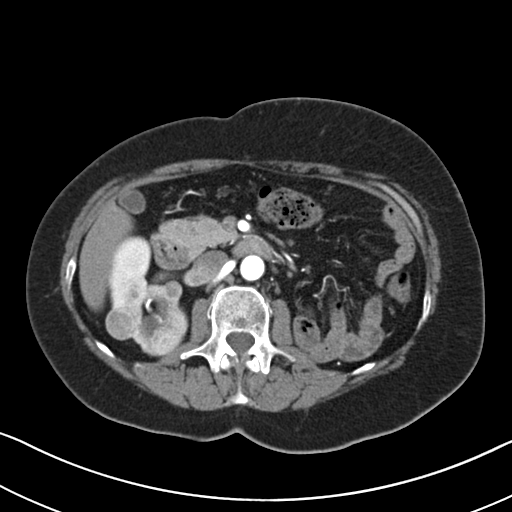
Picture 1: Axial slice of a contrast-enhanced CT (arterial phase), soft-tissue window (W 400, L 40).
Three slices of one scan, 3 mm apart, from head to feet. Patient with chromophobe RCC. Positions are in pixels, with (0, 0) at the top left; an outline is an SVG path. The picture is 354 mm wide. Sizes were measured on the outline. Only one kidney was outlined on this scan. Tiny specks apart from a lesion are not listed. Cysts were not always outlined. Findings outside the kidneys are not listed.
The picture shows the right kidney, outline M129 236H142L149 242L151 257L148 271L145 275L147 281L152 282L155 275L161 273L164 275L162 282L174 280L181 287L178 303L187 320L183 317L169 315L162 321L159 327L153 330L149 338L148 348L151 354L157 355L159 352L169 351L163 355H150L145 353L131 337L138 332L140 328V318L136 310L127 305L111 309L108 279L110 277L113 254L119 243Z.
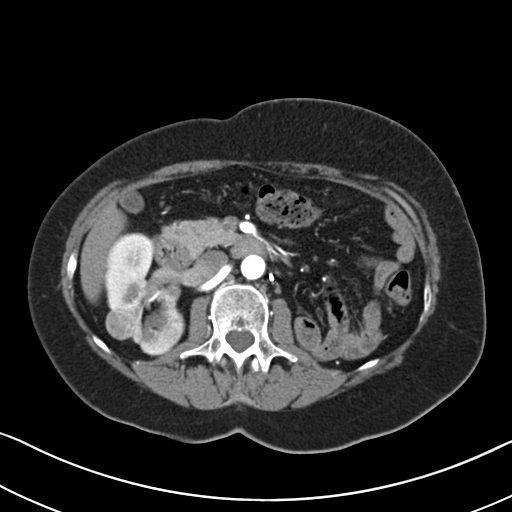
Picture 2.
The right kidney is seen; outline M139 232L148 236L152 241L153 259L146 278H149L153 270L161 268L179 286L176 306L183 319V330L176 345L162 354H147L131 337L136 334L139 327L135 313L123 307L110 310L107 305L104 280L108 251L119 236L126 233Z.
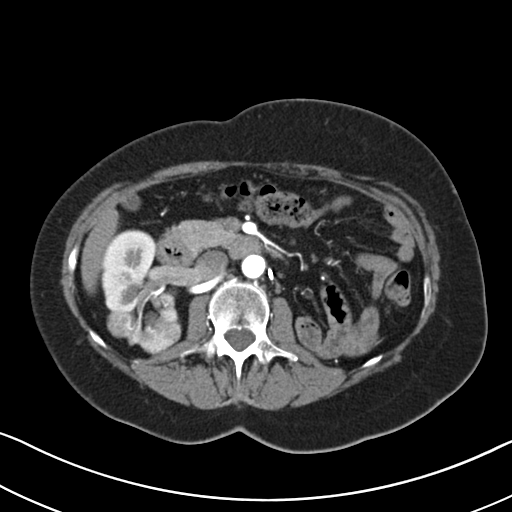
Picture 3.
Right kidney: 88 mm in long axis; outline M126 230H139L151 236L155 244L152 266L166 267L170 280L166 290L174 292L180 330L175 323L166 325L162 335L175 342L153 353L128 342L126 338L137 329L130 313L121 309L110 312L105 303L101 278L105 249L117 233Z.